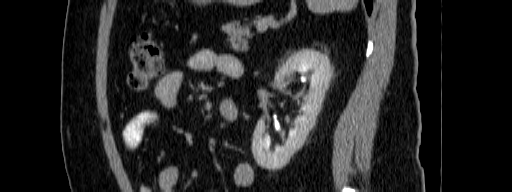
Sagittal reformat of a contrast-enhanced CT, soft-tissue window.
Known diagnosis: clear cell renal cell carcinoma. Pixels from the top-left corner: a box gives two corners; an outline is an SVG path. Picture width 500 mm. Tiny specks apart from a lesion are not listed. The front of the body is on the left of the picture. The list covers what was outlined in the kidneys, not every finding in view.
| Finding | Details | Position |
|---|---|---|
| Left kidney (part 1 of 3) | – | outline M266 92H271L274 95L268 98L273 106L271 107L267 104L265 94Z |
| Left kidney (part 2 of 3) | 6 × 5 mm | box x1=279 y1=102 x2=283 y2=106 |
| Left kidney (part 3 of 3) | – | outline M300 49L324 51L329 56L333 75L316 124L302 147L286 165L275 171L262 168L256 162L251 149V139L257 121L267 110L270 118L267 129L273 139V144L281 143L278 133L274 132L272 116L276 113L280 124L287 133L289 126L284 119L288 115L292 120L300 109L295 100L284 93L287 90L292 95L299 91L303 83L299 74H295L289 83L283 77L277 82L275 88L271 84L275 72L293 51Z |
| Edge of the tumor in the upper pole of the left kidney | 15 × 10 mm | outline M283 77L288 83L285 91H280L277 88V83Z |